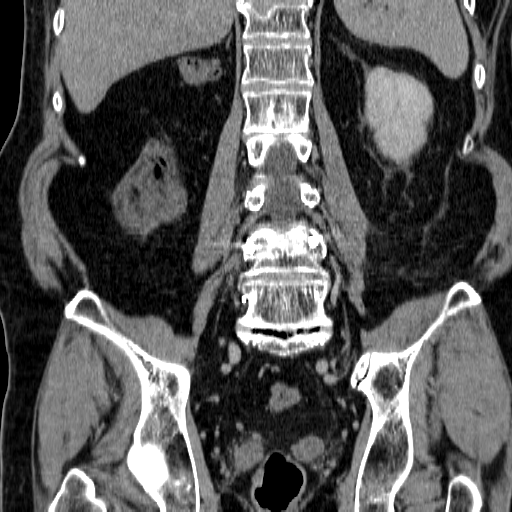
TECHNIQUE: Contrast-enhanced CT (delayed phase), coronal reformat, soft-tissue window.
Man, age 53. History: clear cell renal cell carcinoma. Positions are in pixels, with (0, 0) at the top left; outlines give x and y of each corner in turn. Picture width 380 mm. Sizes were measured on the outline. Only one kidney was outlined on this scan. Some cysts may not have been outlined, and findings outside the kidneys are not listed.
FINDINGS: The left kidney is seen (7.8 cm in long axis); <outline>378 65 398 73 408 73 422 81 433 100 432 117 426 125 426 139 406 165 395 163 380 153 374 141 373 132 363 120 365 75 368 70</outline>.